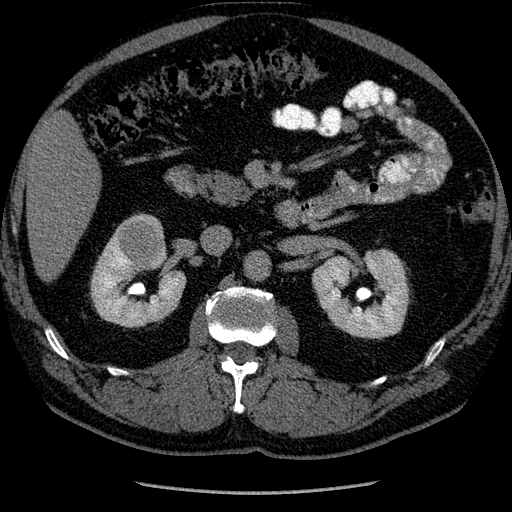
Picture 1: Delayed-phase CT, axial slice, soft-tissue window (W 450, L 110).
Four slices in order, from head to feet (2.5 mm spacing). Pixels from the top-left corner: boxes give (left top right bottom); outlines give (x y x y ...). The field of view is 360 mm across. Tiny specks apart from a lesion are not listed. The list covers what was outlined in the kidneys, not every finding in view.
- Right kidney: outline (142 212 154 215 162 228 155 221 145 217 136 217 120 225 115 236 120 253 132 268 145 271 159 266 164 257 166 248 167 255 175 255 178 258 175 268 185 274 186 283 177 307 170 315 158 322 149 322 137 327 125 327 103 320 97 315 88 294 90 291 88 284 98 255 115 227 129 215)
- Mass in the right kidney: 40 × 34 mm, mean 100 HU; outline (135 218 149 219 160 224 163 233 165 253 159 266 145 270 138 270 130 266 117 246 116 235 120 225)
- Left kidney: 75 mm in long axis; outline (387 248 404 262 410 289 410 303 401 330 379 339 352 336 338 329 328 318 312 287 311 275 327 258 351 254 363 257 368 251)
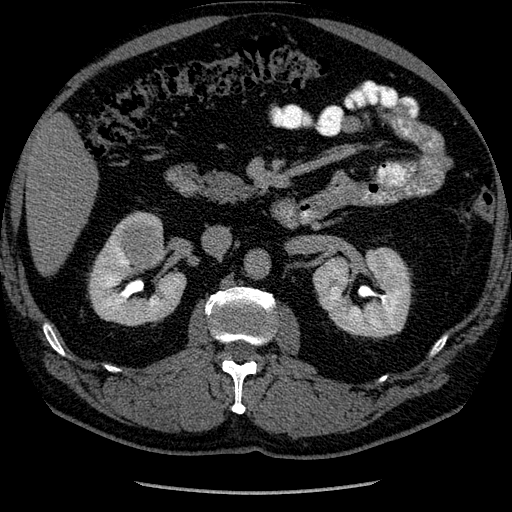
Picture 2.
- Right kidney: outline (142 211 158 215 162 230 158 225 141 218 126 222 116 235 120 252 135 269 146 270 139 275 144 282 147 298 155 290 151 279 163 265 162 263 150 269 163 258 164 246 167 251 166 257 173 254 177 259 175 266 185 275 186 285 172 313 160 321 132 326 104 320 96 315 88 298 87 278 97 254 115 224 126 215)
- Mass in the right kidney: 37 × 33 mm, about 100 HU; outline (141 219 156 224 162 231 163 257 157 266 149 269 137 269 131 266 120 252 117 236 120 228 132 220)
- Left kidney: 75 × 68 mm; outline (389 247 404 261 411 277 411 303 401 331 374 338 355 336 339 329 319 304 312 274 328 258 346 257 347 252 353 251 363 256 373 248)
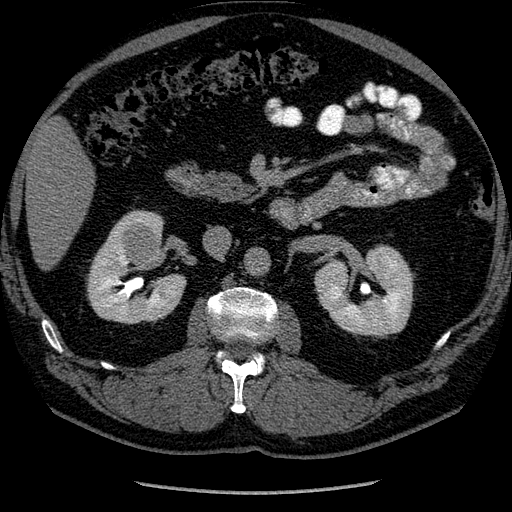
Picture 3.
- Right kidney (part 1 of 2): averaging 175 HU; outline (132 210 153 211 162 216 162 233 149 222 134 220 120 232 118 243 126 259 140 269 156 265 163 255 162 243 167 246 165 258 160 266 143 273 143 289 150 279 176 272 186 278 186 285 179 303 170 314 152 322 127 324 103 319 95 313 86 294 86 275 92 260 114 223 124 214)
- Right kidney (part 2 of 2): 6 × 2 mm; box (164 266 170 271)
- Mass in the right kidney: 36 mm in long axis, averaging 100 HU; outline (135 221 146 222 160 231 163 255 153 267 136 267 124 255 119 243 119 236 125 225)
- Left kidney: 74 × 69 mm; outline (378 244 393 247 402 256 413 275 413 303 403 329 384 337 354 335 341 329 319 303 314 284 315 272 331 258 347 260 344 254 349 251 356 251 364 257)
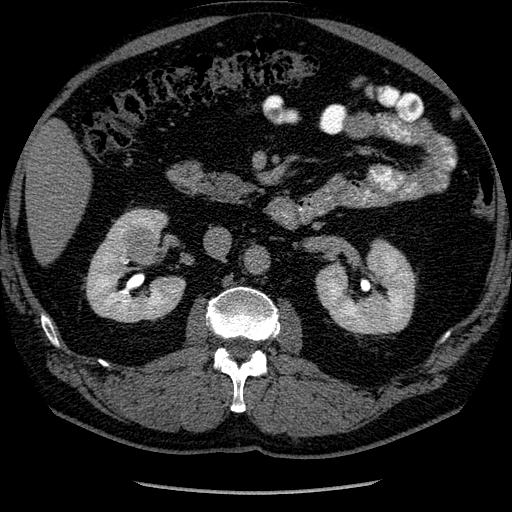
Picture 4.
- Right kidney: mean 175 HU; outline (137 207 159 209 169 216 169 222 161 231 166 237 167 250 160 262 147 267 143 285 147 286 158 276 181 276 186 284 180 300 169 313 154 320 128 323 99 316 88 303 84 288 84 278 93 254 113 222 123 212)
- Mass in the right kidney: 31 × 27 mm, averaging 105 HU; outline (130 225 147 225 157 231 159 239 159 250 158 254 158 258 155 262 148 265 140 265 131 261 126 255 122 237 124 231)
- Left kidney: 74 mm in long axis; outline (379 238 395 246 409 261 416 277 414 307 409 322 398 332 358 334 344 329 332 319 318 298 315 279 318 271 336 258 345 267 348 283 354 292 360 296 366 294 359 288 362 272 358 268 353 270 344 254 353 250 365 264 370 242)
Tissue diagnosis of the mass in the right kidney: renal cell carcinoma of the clear cell type.